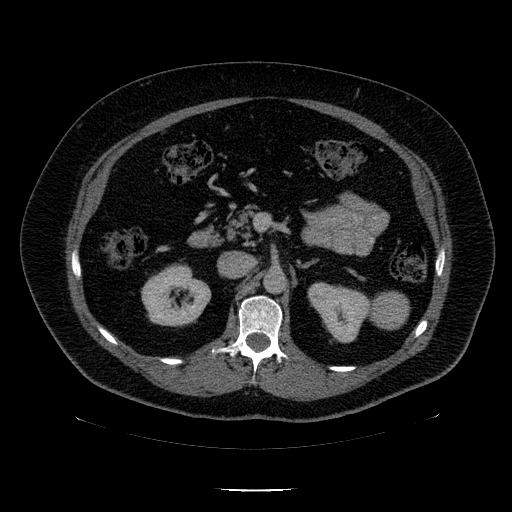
Axial slice of a contrast-enhanced CT, soft-tissue window (W 450, L 110).
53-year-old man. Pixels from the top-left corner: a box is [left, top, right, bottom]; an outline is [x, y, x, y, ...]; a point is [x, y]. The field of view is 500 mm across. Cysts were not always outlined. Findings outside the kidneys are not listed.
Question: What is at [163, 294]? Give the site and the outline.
Answer: Right kidney, 69 × 62 mm, mean 130 HU; outline [171, 264, 188, 265, 193, 277, 203, 281, 210, 290, 210, 300, 195, 321, 183, 326, 163, 326, 151, 322, 141, 299, 141, 288, 148, 278].
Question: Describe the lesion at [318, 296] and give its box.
Answer: Outer part of the tumor in the upper pole of the left kidney, 14 × 9 mm; box [310, 290, 322, 299].
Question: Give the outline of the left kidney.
Answer: Outline [323, 282, 357, 290, 369, 297, 369, 312, 351, 342, 339, 342, 327, 331, 307, 296, 312, 284], 69 × 52 mm, mean 135 HU.